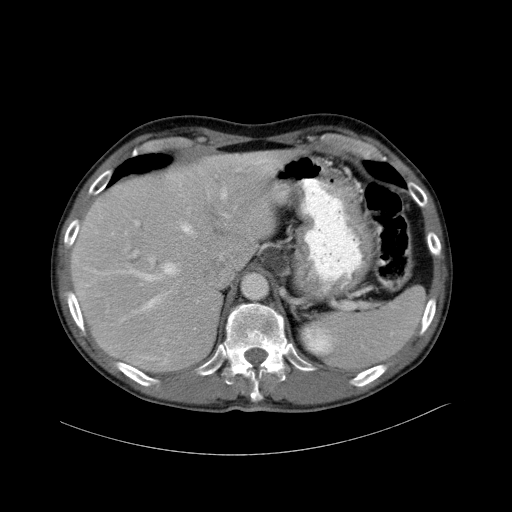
Picture 1: Axial slice of a venous-phase CT, soft-tissue window (W 400, L 90).
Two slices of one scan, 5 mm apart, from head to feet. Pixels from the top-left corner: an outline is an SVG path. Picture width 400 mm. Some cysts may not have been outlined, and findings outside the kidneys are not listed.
- Left kidney: 31 × 22 mm, about 170 HU; outline M311 323L324 329L332 338L333 346L331 351L324 355L317 356L304 350L299 339V330L301 325Z
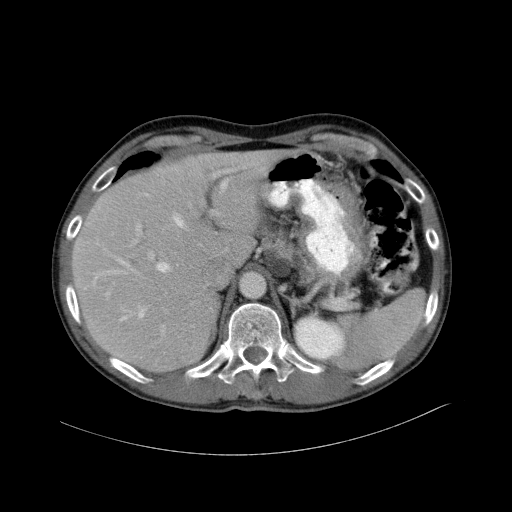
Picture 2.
- Left kidney: 44 mm in long axis, about 205 HU; outline M308 315H318L335 322L344 334L345 346L343 351L337 356L323 361L309 357L296 344L293 331L294 324L299 318Z